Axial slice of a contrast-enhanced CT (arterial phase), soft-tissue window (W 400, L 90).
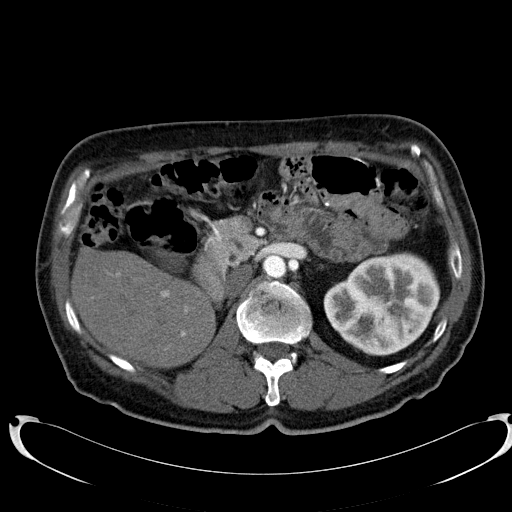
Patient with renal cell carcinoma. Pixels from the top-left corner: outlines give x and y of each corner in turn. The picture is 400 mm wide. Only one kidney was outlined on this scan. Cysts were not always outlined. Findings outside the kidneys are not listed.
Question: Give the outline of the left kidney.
Answer: <outline>399 252 413 253 431 266 439 287 437 306 423 331 407 347 385 355 369 354 348 344 332 327 325 315 325 293 367 259</outline>, 92 mm in long axis.